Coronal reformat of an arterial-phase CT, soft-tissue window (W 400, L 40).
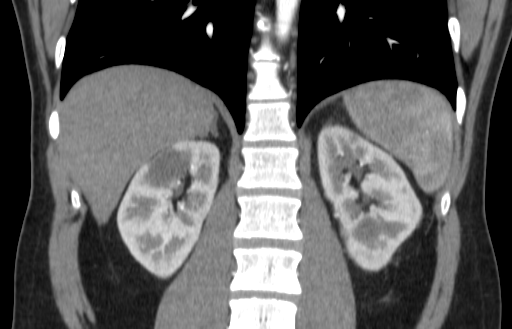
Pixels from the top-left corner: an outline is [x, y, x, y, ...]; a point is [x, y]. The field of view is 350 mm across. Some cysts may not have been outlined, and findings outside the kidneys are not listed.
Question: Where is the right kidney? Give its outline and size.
Answer: Outline [193, 139, 212, 142, 218, 149, 219, 165, 217, 185, 209, 211, 204, 216, 198, 237, 182, 264, 168, 277, 158, 277, 137, 262, 127, 248, 117, 226, 118, 208, 129, 183, 141, 165, 156, 155, 150, 170, 157, 177, 169, 180, 178, 176, 184, 170, 181, 154, 178, 150, 168, 150, 169, 146, 175, 142], 100 × 58 mm.
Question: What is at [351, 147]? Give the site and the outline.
Answer: Left kidney; outline [327, 124, 341, 124, 391, 155, 403, 170, 420, 203, 421, 213, 415, 228, 397, 247, 386, 264, 376, 270, 362, 268, 348, 252, 334, 208, 321, 183, 317, 143, 321, 129].